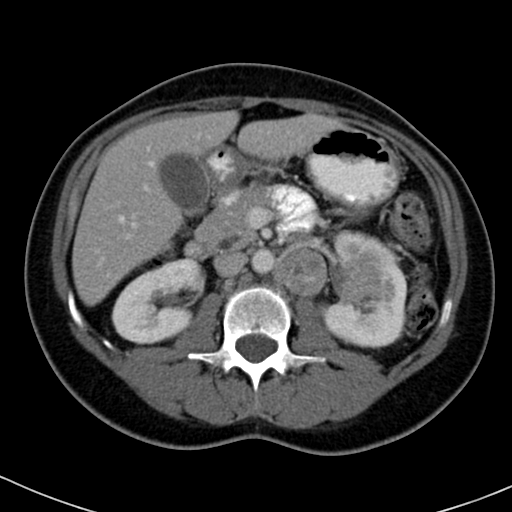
Picture 1: Venous-phase CT, axial slice, soft-tissue window (W 450, L 110).
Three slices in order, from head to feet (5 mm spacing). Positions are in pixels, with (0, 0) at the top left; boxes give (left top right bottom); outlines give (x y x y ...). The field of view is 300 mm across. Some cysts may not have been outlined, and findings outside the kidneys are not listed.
The right kidney is seen (63 mm in long axis); outline (182 258 190 258 200 265 204 282 192 303 192 318 186 328 173 337 153 343 129 341 116 332 111 318 112 308 130 281 143 272). The edge of the mass in the left kidney is seen (28 × 26 mm); outline (367 255 373 258 382 272 378 293 370 296 349 296 344 292 340 284 343 279 343 262 351 257). Left kidney: 72 × 54 mm; outline (340 233 360 233 380 240 394 252 405 276 403 332 397 342 388 346 367 348 345 343 330 333 322 319 322 304 332 302 336 297 333 277 338 259 334 243).
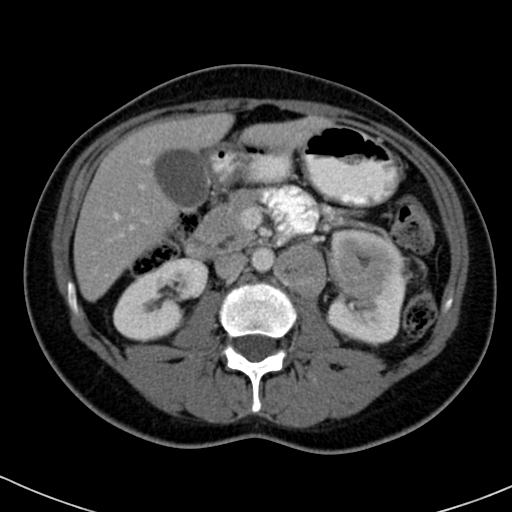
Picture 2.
The picture shows the right kidney, 64 × 38 mm; outline (175 258 191 258 206 266 207 276 204 289 199 296 180 303 183 319 172 332 140 341 121 334 116 329 112 319 116 303 138 276). The picture shows the outer part of the mass in the left kidney (part 1 of 2), 38 × 34 mm; outline (356 244 382 249 391 258 391 274 383 292 373 300 362 301 345 295 331 278 330 262 345 248). The outer part of the mass in the left kidney (part 2 of 2) is seen (6 × 2 mm); box (402 265 405 275). The picture shows the left kidney, outline (339 230 364 230 391 240 403 257 401 272 407 281 398 332 391 341 378 344 356 341 331 327 326 318 330 303 336 296 334 284 345 295 363 302 373 301 383 292 394 266 391 258 382 249 358 243 344 248 330 261 331 237).
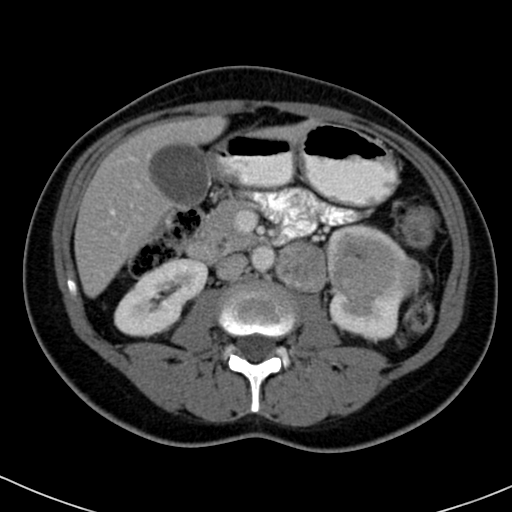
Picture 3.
The right kidney is seen (64 mm in long axis); outline (175 258 188 258 206 265 204 287 185 304 179 318 169 329 150 335 133 335 121 332 116 327 114 320 116 307 143 274). The picture shows the left kidney (part 1 of 2), outline (351 225 369 226 387 234 405 252 371 234 350 234 340 240 329 263 328 260 331 234 336 229). Left kidney (part 2 of 2): 46 mm in long axis; outline (333 288 360 306 370 306 377 299 394 294 405 298 398 308 397 328 391 337 372 341 338 328 331 319 329 309). The picture shows a mass in the left kidney, 56 × 41 mm; outline (370 235 383 239 416 260 421 267 423 278 419 289 410 296 403 297 393 293 379 297 370 305 361 305 349 300 331 284 331 256 340 240 345 237).
Pathology of the mass in the left kidney: papillary RCC.